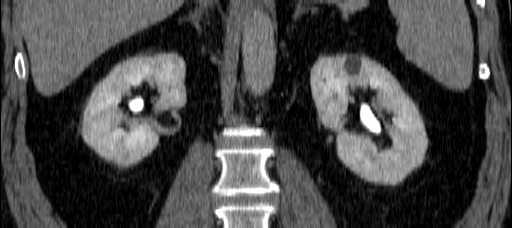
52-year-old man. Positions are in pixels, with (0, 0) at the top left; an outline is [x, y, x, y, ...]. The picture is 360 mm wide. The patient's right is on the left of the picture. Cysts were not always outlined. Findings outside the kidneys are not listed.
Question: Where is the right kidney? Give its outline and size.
Answer: Outline [147, 50, 152, 53, 174, 50, 186, 64, 186, 101, 178, 116, 163, 113, 159, 118, 160, 123, 170, 125, 169, 134, 160, 136, 156, 149, 133, 166, 116, 166, 97, 155, 83, 141, 81, 133, 82, 110, 96, 82, 114, 64], 92 mm in long axis.
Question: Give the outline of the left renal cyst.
Answer: Outline [353, 53, 356, 54, 361, 61, 361, 65, 358, 73, 351, 77, 343, 69, 343, 65, 344, 61, 346, 60, 350, 54], 17 × 13 mm, averaging 15 HU.
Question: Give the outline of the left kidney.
Answer: Outline [322, 54, 349, 54, 342, 68, 351, 78, 358, 73, 362, 66, 357, 54, 365, 54, 378, 61, 397, 78, 418, 107, 426, 128, 428, 145, 420, 166, 399, 184, 375, 184, 366, 181, 344, 166, 337, 156, 333, 133, 319, 123, 311, 95, 310, 68], 106 mm in long axis.
Coronal reformat of a delayed-phase CT, soft-tissue window (W 450, L 110).